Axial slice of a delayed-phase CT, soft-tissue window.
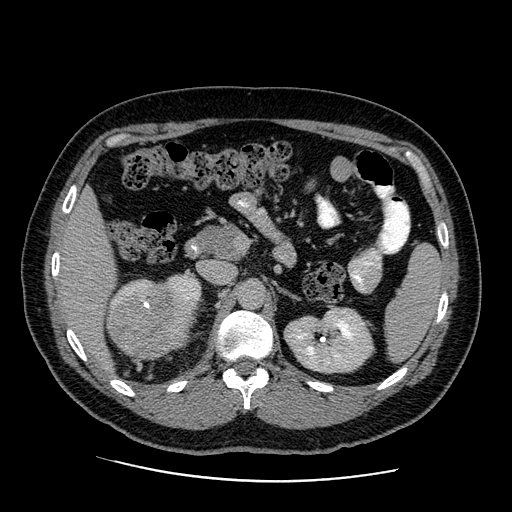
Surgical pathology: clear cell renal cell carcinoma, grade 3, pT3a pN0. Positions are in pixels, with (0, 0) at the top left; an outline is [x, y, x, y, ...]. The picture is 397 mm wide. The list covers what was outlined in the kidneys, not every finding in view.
[{"finding": "right kidney (part 1 of 2)", "outline": "[141, 278, 158, 282, 133, 292, 108, 313, 111, 298, 123, 284]"}, {"finding": "right kidney (part 2 of 2)", "outline": "[186, 272, 191, 273, 200, 282, 201, 294, 198, 303, 197, 294, 192, 289, 191, 282, 187, 279, 181, 278, 176, 281, 160, 281, 175, 274]"}, {"finding": "region outlined for the mass in the right kidney", "outline": "[181, 279, 190, 281, 192, 289, 197, 294, 197, 308, 190, 328, 190, 340, 184, 348, 148, 360, 123, 353, 109, 338, 106, 329, 108, 314, 133, 292, 159, 282, 176, 282]"}, {"finding": "left kidney", "details": "73 × 53 mm", "outline": "[336, 307, 357, 311, 366, 324, 374, 350, 360, 368, 352, 371, 325, 373, 306, 368, 297, 361, 283, 338, 286, 324, 303, 316, 309, 315, 320, 319, 327, 311]"}]